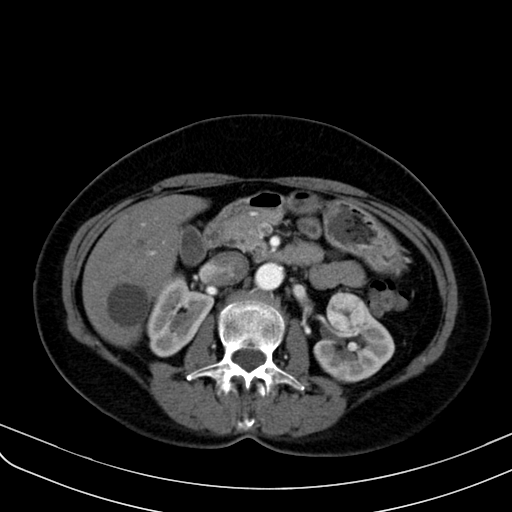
Picture 1: Axial slice of a contrast-enhanced CT (arterial phase), soft-tissue window (W 450, L 110).
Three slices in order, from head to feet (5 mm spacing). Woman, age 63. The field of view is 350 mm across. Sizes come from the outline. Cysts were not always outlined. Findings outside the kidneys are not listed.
A cyst in the upper pole of the right kidney is seen (3.0 cm in long axis, averaging 5 HU). The picture shows the right kidney, 5.9 × 3.8 cm, mean 125 HU. Left renal mass: 3.3 cm in long axis, averaging 175 HU. The picture shows the left kidney, 5.5 × 3.9 cm.
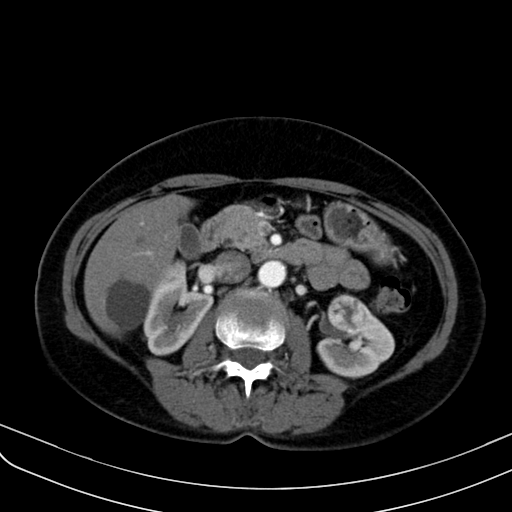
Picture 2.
The picture shows a cyst in the upper pole of the right kidney, 3.2 cm in long axis, averaging 0 HU. The picture shows the right kidney, 6.7 cm in long axis. A left renal mass is seen (3.0 × 2.8 cm, mean 140 HU). The left kidney is seen.
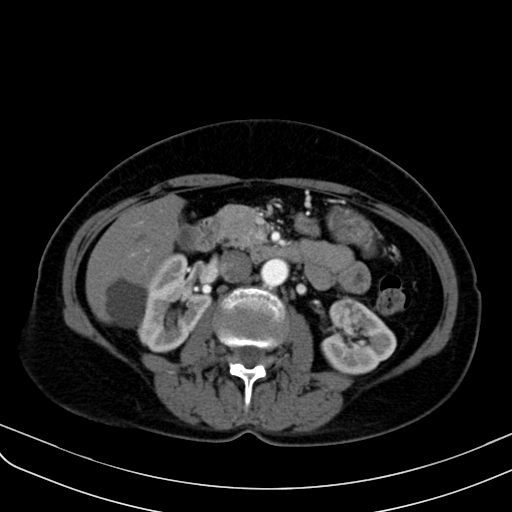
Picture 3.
A cyst in the upper pole of the right kidney is seen (3.2 cm in long axis, mean 5 HU). The right kidney is seen (7.0 cm in long axis). Left renal mass: 2.5 × 2.3 cm, averaging 130 HU. The left kidney is seen.
The left renal mass proved to be clear cell RCC.